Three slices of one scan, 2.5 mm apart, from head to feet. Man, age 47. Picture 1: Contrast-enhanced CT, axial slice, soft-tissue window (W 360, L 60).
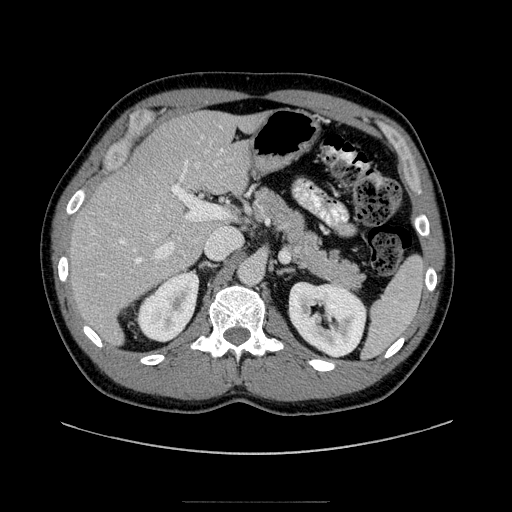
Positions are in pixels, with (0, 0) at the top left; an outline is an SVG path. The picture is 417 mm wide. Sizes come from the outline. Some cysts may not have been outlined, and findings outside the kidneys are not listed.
[{"finding": "right kidney", "details": "6.6 cm in long axis, mean 160 HU", "outline": "M188 272L196 274L199 282L192 317L184 329L165 342L148 338L136 320L142 301L173 276Z"}, {"finding": "left kidney", "details": "7.3 × 5.6 cm, about 155 HU", "outline": "M299 282L316 286L329 284L343 287L360 298L366 309V319L361 338L352 352L332 356L301 337L288 314L291 286Z"}]
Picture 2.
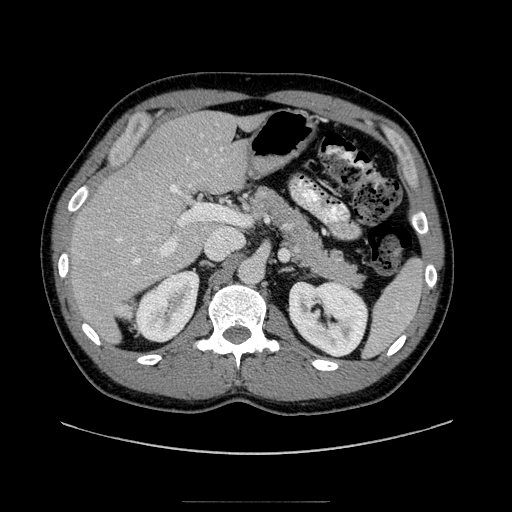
[{"finding": "edge of the region outlined for the tumor in the right kidney", "outline": "M120 301H135L137 306L132 318L124 320L116 317L114 310L115 303Z"}, {"finding": "right kidney", "details": "6.7 × 4.3 cm, about 160 HU", "outline": "M191 271L198 274L199 284L192 316L183 329L163 342L148 340L141 335L133 317L141 297L172 274Z"}, {"finding": "left kidney", "details": "7.3 × 5.7 cm, averaging 160 HU", "outline": "M301 281L314 286L331 282L349 288L361 297L366 307V326L362 339L351 353L339 356L327 354L309 343L297 331L288 310L289 292L292 285Z"}]
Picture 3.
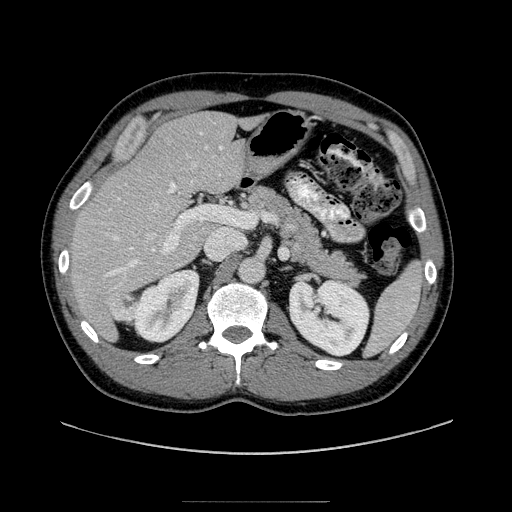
[{"finding": "region outlined for the tumor in the right kidney", "outline": "M113 293L138 297L139 303L134 319L128 321L115 320L106 303L107 297Z"}, {"finding": "right kidney", "details": "7.0 cm in long axis, about 155 HU", "outline": "M181 270L196 272L199 284L192 314L180 331L162 342H151L139 336L131 321L136 314L140 303L139 296L143 290L157 284L163 277Z"}, {"finding": "left kidney", "details": "7.3 cm in long axis, about 155 HU", "outline": "M328 280L337 281L351 286L364 297L368 310L366 330L354 350L349 354H330L309 343L297 331L288 308L289 292L294 284L305 282L315 288Z"}]